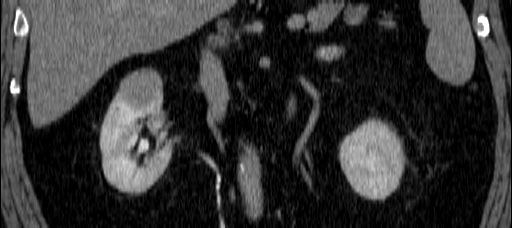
Coronal reformat of a delayed-phase CT, soft-tissue window (W 450, L 110).
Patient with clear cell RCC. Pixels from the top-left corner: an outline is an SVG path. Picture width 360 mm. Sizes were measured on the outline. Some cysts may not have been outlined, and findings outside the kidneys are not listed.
The right kidney is seen (7.4 × 5.7 cm); outline M116 93L133 110L152 107L162 97L165 116L172 122L167 133L179 137L161 177L139 195L118 191L102 173L99 128Z. A tumor in the right kidney is seen (3.3 × 2.8 cm, averaging 100 HU); outline M140 68H153L158 72L161 78V98L154 105L145 109H132L118 95L117 90L119 83L131 71H137Z. The picture shows the left kidney, 5.8 × 4.6 cm, about 160 HU; outline M370 118H379L394 128L401 140L405 158L398 187L386 198H363L351 188L340 166L339 146L344 136Z.